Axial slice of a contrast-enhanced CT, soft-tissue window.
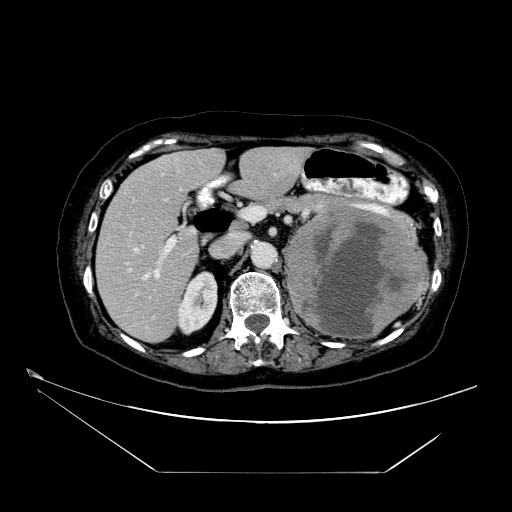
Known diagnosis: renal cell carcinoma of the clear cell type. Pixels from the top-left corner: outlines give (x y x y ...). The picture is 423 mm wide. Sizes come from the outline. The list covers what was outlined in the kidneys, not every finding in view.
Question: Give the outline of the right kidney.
Answer: Outline (202 271 208 271 217 284 215 309 211 318 200 329 184 334 178 326 179 305 189 281), 5.6 × 2.9 cm.
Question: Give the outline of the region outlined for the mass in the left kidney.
Answer: Outline (338 199 368 207 377 213 384 250 393 266 406 273 420 269 425 272 425 280 408 310 389 323 376 337 369 339 332 337 308 326 294 310 287 288 284 254 292 235 324 205).